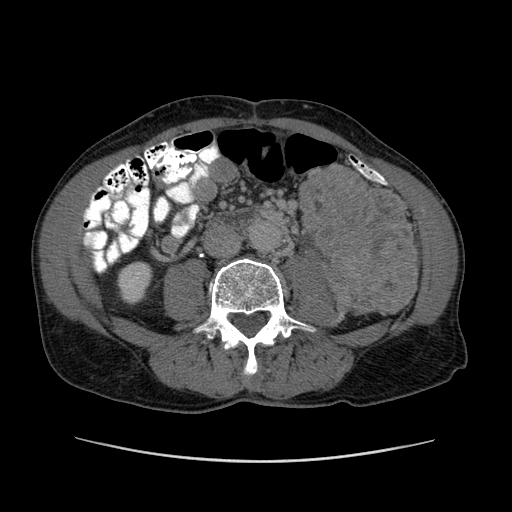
Picture 1: Axial slice of a delayed-phase CT, soft-tissue window.
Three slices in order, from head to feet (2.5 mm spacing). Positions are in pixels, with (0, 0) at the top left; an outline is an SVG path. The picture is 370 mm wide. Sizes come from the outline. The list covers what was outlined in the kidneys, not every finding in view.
[{"finding": "right kidney", "details": "32 mm in long axis", "outline": "M142 262L151 267L152 278L143 298L134 304H130L123 301L120 297L117 283L118 273L122 268L132 263Z"}, {"finding": "left renal mass", "details": "120 mm in long axis", "outline": "M336 163L353 169L369 184L392 190L404 200L407 207L406 217L411 224L418 251L417 288L409 305L395 313L386 314L376 311L357 313L337 308L322 268L323 257L303 234L299 188L310 173Z"}]
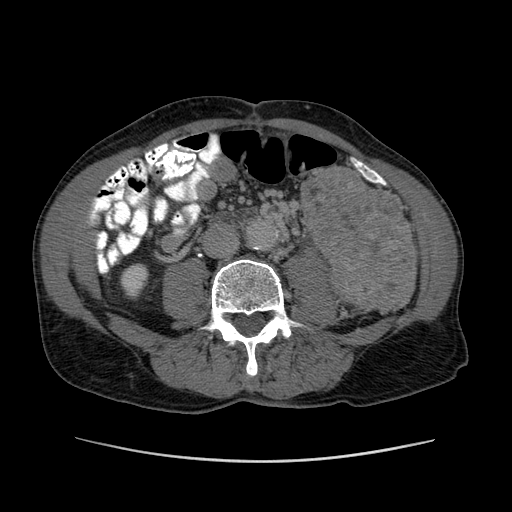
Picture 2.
[{"finding": "right kidney", "details": "27 × 20 mm", "outline": "M141 264L145 265L147 269L148 273L147 281L140 296L134 300L129 299L123 294L119 280L121 272L131 265Z"}, {"finding": "left renal mass", "details": "118 × 72 mm", "outline": "M332 165L350 168L368 186L389 190L401 199L417 251L415 289L405 306L382 313L376 309L362 311L339 303L331 289L324 259L305 236L301 220L300 186L318 169Z"}]
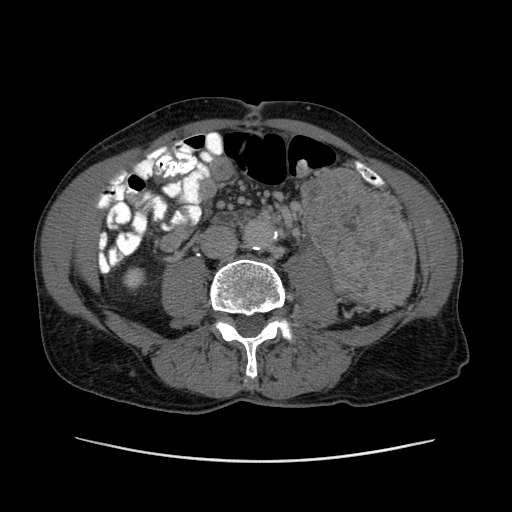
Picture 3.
[{"finding": "right kidney", "details": "17 × 13 mm", "outline": "M137 268L143 271V278L137 288L132 290L125 283V277L129 270Z"}, {"finding": "left renal mass", "details": "114 mm in long axis", "outline": "M324 168L350 169L359 175L366 186L390 192L399 199L415 250V277L411 292L403 304L389 310H380L351 301L335 293L325 259L311 244L302 222L301 186Z"}]
Pathology of the left renal mass: clear cell renal cell carcinoma.